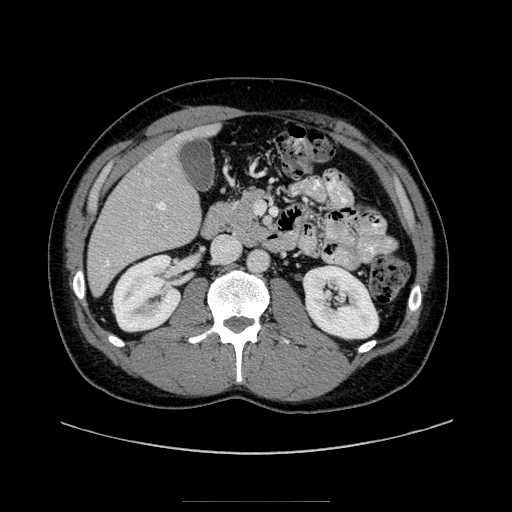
TECHNIQUE: Contrast-enhanced CT, axial slice, soft-tissue window (W 360, L 60).
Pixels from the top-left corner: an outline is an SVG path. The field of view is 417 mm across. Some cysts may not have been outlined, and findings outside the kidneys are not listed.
FINDINGS:
1. The picture shows the right kidney, 7.2 × 5.2 cm; outline M167 255L180 293L178 304L168 319L156 327L142 331H124L118 326L112 310L114 287L122 273L133 264L153 256Z.
2. The left kidney is seen (7.5 × 5.1 cm); outline M328 265L353 274L365 286L377 312V331L365 338L348 339L322 330L310 318L306 307L303 285L305 274L311 269Z.